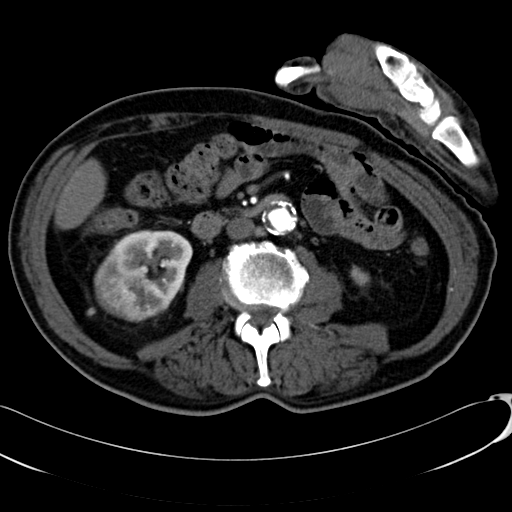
Arterial-phase CT, axial slice, soft-tissue window (W 450, L 110).
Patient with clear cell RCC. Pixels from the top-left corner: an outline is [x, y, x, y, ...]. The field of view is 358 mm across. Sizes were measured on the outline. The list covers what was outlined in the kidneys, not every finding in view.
Outer part of the tumor in the right kidney: 4.6 cm in long axis; outline [114, 262, 119, 269, 134, 275, 142, 283, 144, 293, 140, 293, 141, 296, 137, 302, 138, 312, 141, 315, 136, 320, 121, 318, 107, 312, 99, 304, 95, 296, 94, 277, 103, 264]. The right kidney is seen; outline [143, 230, 172, 231, 185, 237, 191, 245, 192, 254, 185, 278, 170, 305, 164, 311, 142, 321, 130, 321, 136, 321, 141, 315, 138, 302, 141, 296, 140, 293, 145, 293, 144, 286, 135, 275, 119, 269, 114, 262, 100, 265, 110, 249, 123, 235]. Left kidney: 1.7 × 1.2 cm; outline [353, 266, 356, 266, 368, 273, 370, 279, 367, 286, 360, 286, 354, 282, 350, 274].